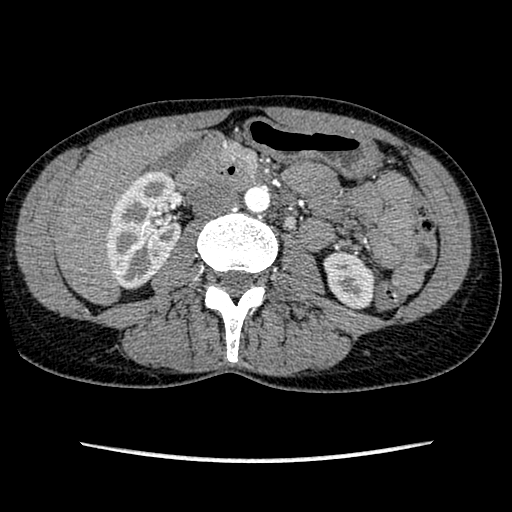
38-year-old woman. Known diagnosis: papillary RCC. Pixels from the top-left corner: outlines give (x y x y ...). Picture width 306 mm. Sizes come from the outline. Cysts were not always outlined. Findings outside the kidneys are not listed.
| Finding | Details | Position |
|---|---|---|
| Right kidney | 7.4 × 4.4 cm | outline (149 171 165 172 173 179 180 200 172 211 178 214 180 237 156 274 138 288 127 289 115 279 109 264 107 236 110 214 119 196 135 179) |
| Left kidney | 3.9 cm in long axis | outline (332 252 352 253 372 271 374 284 369 306 359 309 352 308 336 299 327 284 324 266 325 256) |
Contrast-enhanced CT (arterial phase), axial slice, soft-tissue window.